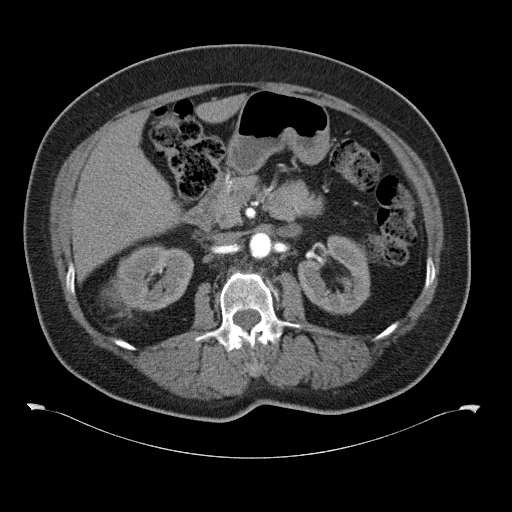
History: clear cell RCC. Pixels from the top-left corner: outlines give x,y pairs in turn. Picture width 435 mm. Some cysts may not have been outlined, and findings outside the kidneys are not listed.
The picture shows the edge of the mass in the middle part of the right kidney, 26 × 21 mm; outline (114,279,120,280,124,283,126,288,127,300,126,304,119,308,110,305,108,299,103,298,102,296,102,290,109,287,111,285,110,281). The picture shows the right kidney, 70 × 56 mm, averaging 45 HU; outline (146,245,161,245,168,249,184,250,190,254,193,266,191,277,181,297,164,307,151,311,125,305,128,300,124,283,115,278,120,259). The picture shows the left kidney, 68 × 60 mm, averaging 50 HU; outline (332,235,349,238,365,253,370,283,369,295,352,312,329,312,313,303,306,296,298,278,299,263,313,250,319,253,317,246,326,244,328,237).
Axial slice of a contrast-enhanced CT, soft-tissue window (W 400, L 40).